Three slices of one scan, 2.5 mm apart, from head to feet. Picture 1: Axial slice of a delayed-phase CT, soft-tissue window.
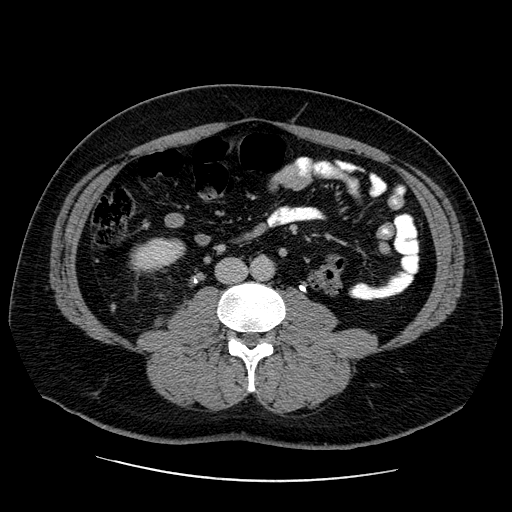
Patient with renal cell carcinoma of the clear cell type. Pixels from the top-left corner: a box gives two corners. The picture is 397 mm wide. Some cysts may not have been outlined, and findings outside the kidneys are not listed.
FINDINGS: The picture shows the right kidney, 46 mm in long axis; box x1=129 y1=237 x2=186 y2=272.
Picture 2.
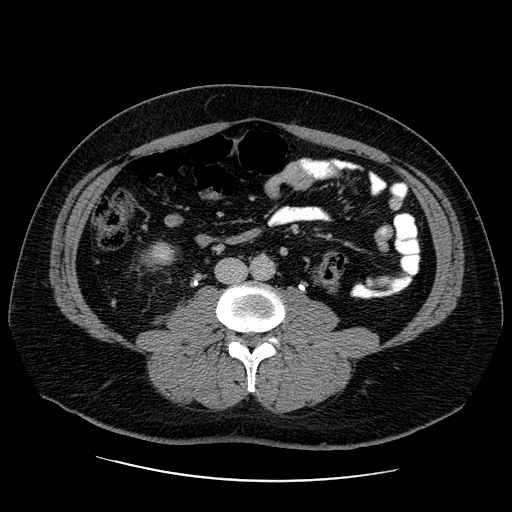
FINDINGS: The right kidney is seen (29 mm in long axis); box x1=140 y1=241 x2=175 y2=266.
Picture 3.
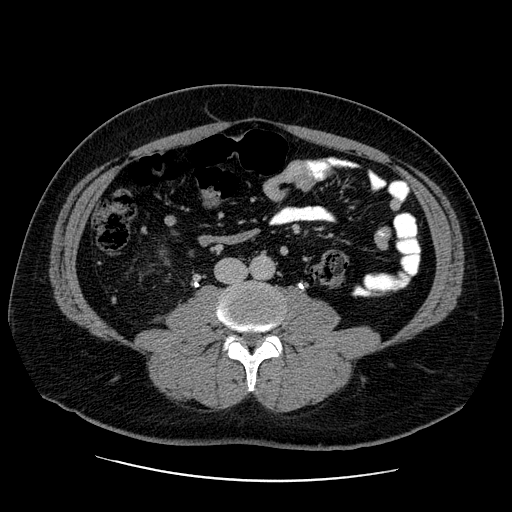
FINDINGS: Right kidney: 4 × 3 mm; box x1=160 y1=250 x2=164 y2=254.